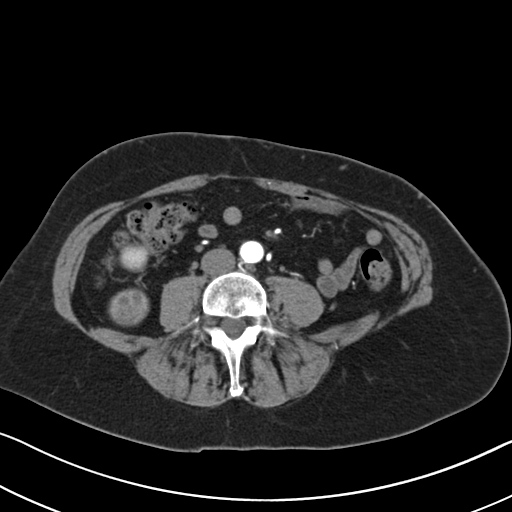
Picture 1: Axial slice of a contrast-enhanced CT (arterial phase), soft-tissue window.
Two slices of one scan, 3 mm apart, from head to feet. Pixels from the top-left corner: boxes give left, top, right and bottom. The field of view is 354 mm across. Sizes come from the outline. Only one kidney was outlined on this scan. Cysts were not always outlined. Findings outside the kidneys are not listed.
The picture shows a right renal mass, 2.9 cm in long axis; <box>108 288 148 324</box>. Right kidney: 2.2 × 2.0 cm; <box>119 244 149 271</box>.
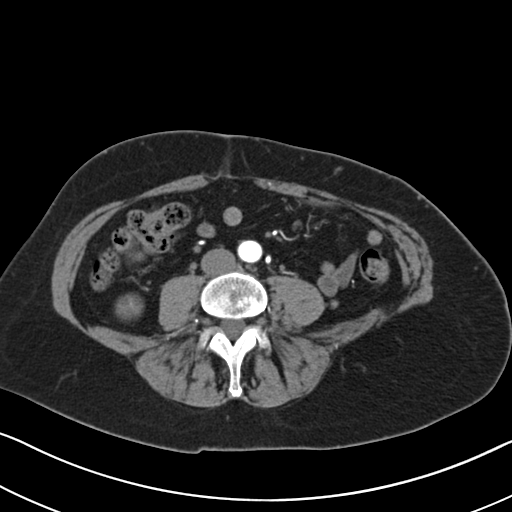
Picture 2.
Edge of the right renal mass: 2.0 × 1.7 cm; <box>116 294 142 318</box>.
Tissue diagnosis of the right renal mass: chromophobe RCC.